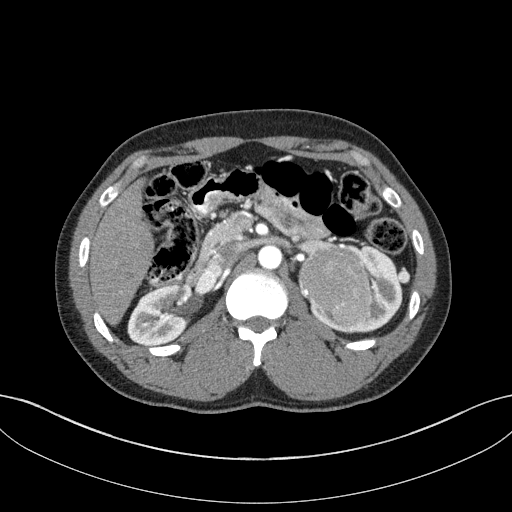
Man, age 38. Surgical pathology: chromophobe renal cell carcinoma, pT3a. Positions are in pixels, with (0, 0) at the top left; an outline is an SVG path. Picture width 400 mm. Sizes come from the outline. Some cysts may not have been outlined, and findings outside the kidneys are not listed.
The right kidney is seen (61 × 41 mm); outline M165 286H189L190 295L184 312L189 321L180 334L168 342L156 345L133 341L128 332V324L142 296Z. Tumor in the left kidney: 66 × 52 mm, mean 90 HU; outline M325 245L347 248L355 252L368 277V310L356 323L337 322L307 299L301 288L299 276L301 264Z. The picture shows the left kidney, outline M350 246L359 249L370 246L387 255L395 265L401 288V302L394 315L386 323L369 331L346 332L337 330L319 321L312 314L310 301L340 324H356L366 316L371 300L369 277L360 257L348 248Z.
Axial slice of an arterial-phase CT, soft-tissue window (W 400, L 40).